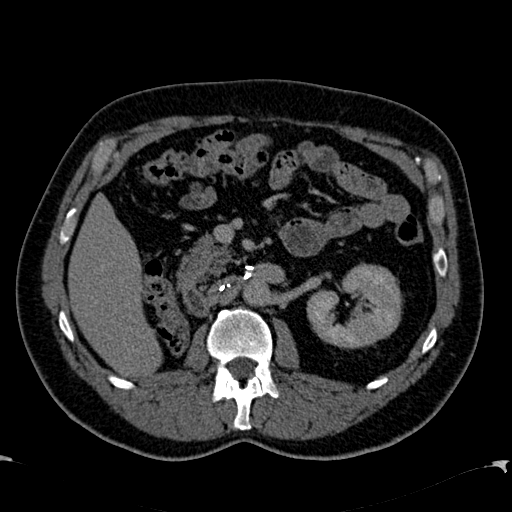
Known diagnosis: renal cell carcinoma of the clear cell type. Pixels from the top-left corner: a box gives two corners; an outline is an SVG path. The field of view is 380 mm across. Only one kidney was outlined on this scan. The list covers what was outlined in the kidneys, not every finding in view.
Left kidney (part 1 of 2): 4 × 3 mm; box x1=345 y1=302 x2=349 y2=306. The left kidney (part 2 of 2) is seen (73 mm in long axis, averaging 100 HU); outline M361 263L388 269L396 279L401 296L400 320L388 337L372 345L353 349L340 348L321 341L307 317L306 306L309 296L320 289L337 293L339 300L333 309L335 321L344 324L358 298L340 292L335 283L340 284L346 273Z.
Axial slice of a delayed-phase CT, soft-tissue window (W 450, L 110), mean of 3 thin slices.